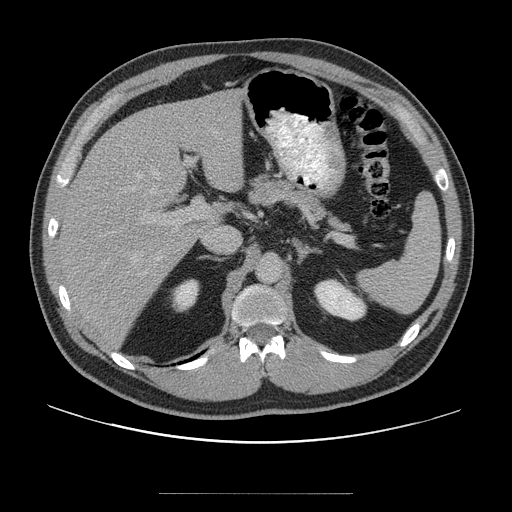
Picture 1: Axial slice of a contrast-enhanced CT, soft-tissue window.
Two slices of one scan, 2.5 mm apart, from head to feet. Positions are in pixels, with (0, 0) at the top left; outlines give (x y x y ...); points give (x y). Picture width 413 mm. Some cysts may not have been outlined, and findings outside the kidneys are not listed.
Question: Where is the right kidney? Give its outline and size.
Answer: Outline (192 278 198 281 199 290 195 302 186 311 174 311 171 306 171 290 187 279), 31 × 21 mm.
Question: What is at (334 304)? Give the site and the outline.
Answer: Left kidney, 48 × 28 mm; outline (330 278 337 279 341 283 350 285 353 292 364 299 366 310 364 316 350 321 323 311 319 306 314 295 314 286 320 281).
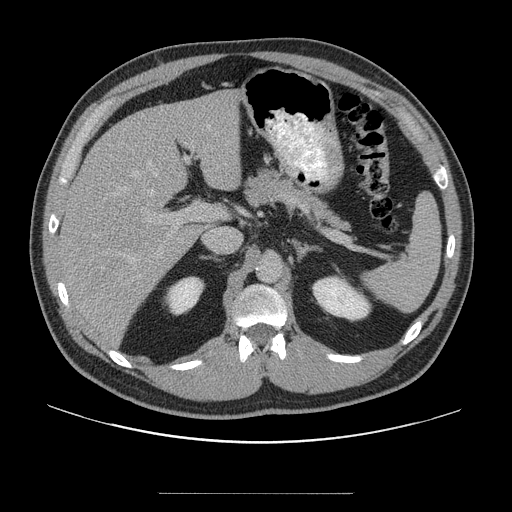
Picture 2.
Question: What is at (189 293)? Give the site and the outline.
Answer: Right kidney, 37 × 26 mm; outline (188 276 195 276 202 279 204 288 191 309 177 315 169 312 164 298 167 287).
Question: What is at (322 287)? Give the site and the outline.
Answer: Left kidney, 52 × 32 mm; outline (326 276 344 277 368 298 371 310 365 318 353 321 327 313 316 302 312 285).